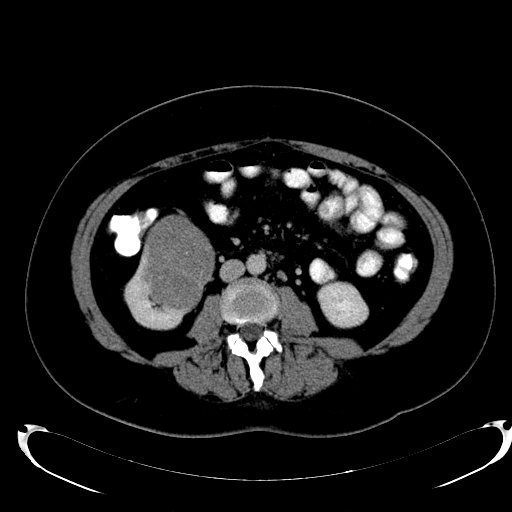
Picture 1: Axial slice of a contrast-enhanced CT, soft-tissue window (W 300, L 70).
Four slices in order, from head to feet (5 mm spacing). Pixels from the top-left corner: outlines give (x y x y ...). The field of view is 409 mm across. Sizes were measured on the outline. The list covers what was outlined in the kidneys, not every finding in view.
The picture shows the right kidney, mean 125 HU; outline (141 258 143 266 140 278 147 287 150 299 169 310 188 312 174 328 156 330 141 325 132 316 124 299 125 286). A right renal mass is seen (7.9 cm in long axis, averaging 55 HU); outline (170 215 186 216 204 233 214 252 211 279 205 285 200 299 188 311 169 309 150 298 147 287 141 278 144 266 142 254 147 233 155 223). The left kidney is seen (4.5 × 3.5 cm, about 140 HU); outline (335 282 345 282 355 286 368 308 366 318 360 324 351 327 334 326 321 309 317 297 319 288).
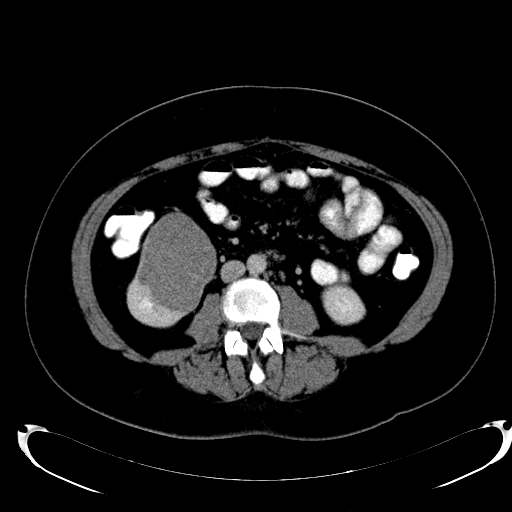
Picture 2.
The picture shows the right kidney, averaging 130 HU; outline (136 271 138 282 145 287 151 302 170 312 186 314 174 325 162 328 148 326 136 320 126 300 128 285). The picture shows a right renal mass, 8.2 cm in long axis, averaging 55 HU; outline (175 212 189 217 205 232 216 259 213 277 205 285 196 306 186 313 170 311 152 302 145 287 137 279 143 244 150 227 163 216). The picture shows the left kidney, 3.9 cm in long axis, averaging 130 HU; outline (333 285 349 286 359 296 365 309 365 314 360 321 343 325 336 323 327 314 323 306 321 295 324 288).
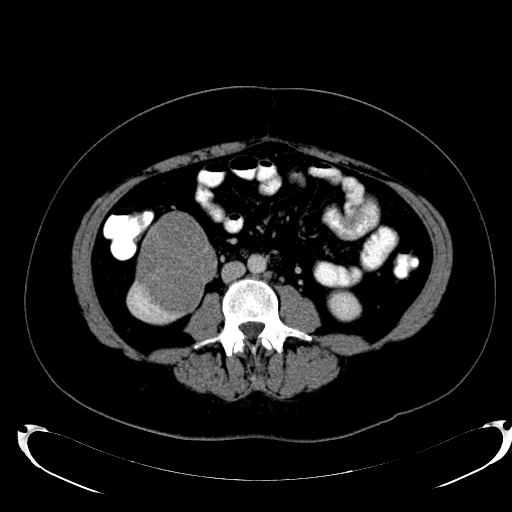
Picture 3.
The picture shows the right kidney, about 130 HU; outline (135 280 143 289 146 300 160 310 183 315 161 325 147 323 131 314 126 302 131 285). Right renal mass: 8.3 × 6.6 cm, about 60 HU; outline (172 211 188 214 201 226 214 251 217 263 216 273 205 285 197 306 192 312 185 314 168 313 149 303 143 288 135 279 138 256 147 231 163 214). Left kidney: 3.0 cm in long axis, mean 125 HU; outline (335 290 344 290 352 293 360 303 361 309 360 315 353 319 345 321 337 318 331 314 328 305 328 298 331 292).
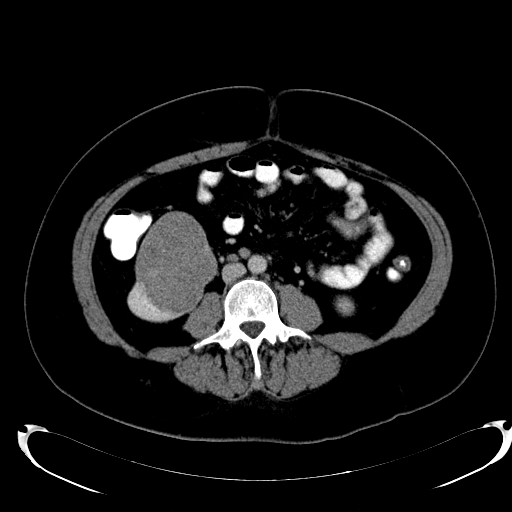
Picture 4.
Right kidney: about 125 HU; outline (136 282 148 302 158 310 173 315 183 314 164 321 146 320 131 313 127 298). Right renal mass: 8.3 × 6.6 cm, about 55 HU; outline (173 211 192 216 201 226 217 266 217 273 205 285 195 307 179 314 162 312 148 302 136 281 137 254 148 230 163 214). The left kidney is seen (1.7 cm in long axis, averaging 65 HU); outline (338 297 346 297 352 301 354 307 351 314 342 314 337 311 335 302).
Tissue diagnosis of the right renal mass: chromophobe RCC.